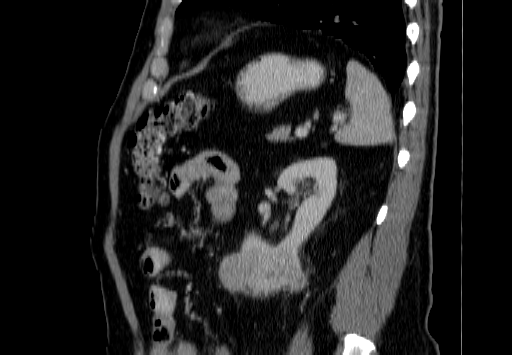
Sagittal reformat of a contrast-enhanced CT (venous phase), soft-tissue window (W 400, L 90).
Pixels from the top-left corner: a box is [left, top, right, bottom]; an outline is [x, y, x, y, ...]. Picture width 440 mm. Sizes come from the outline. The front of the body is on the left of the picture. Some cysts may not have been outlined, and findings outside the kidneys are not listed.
- Left kidney (part 1 of 4): outline [253, 230, 259, 233, 263, 237, 268, 239, 274, 246, 255, 246, 250, 249, 240, 248, 244, 236]
- Left kidney (part 2 of 4): outline [270, 207, 270, 217, 263, 225, 263, 218, 266, 214, 267, 210]
- Left kidney (part 3 of 4): 0.8 × 0.6 cm; box [271, 221, 277, 229]
- Left kidney (part 4 of 4): 8.7 cm in long axis; outline [311, 157, 331, 157, 335, 161, 337, 169, 337, 184, 332, 203, 324, 217, 299, 251, 288, 244, 278, 243, 286, 234, 285, 216, 288, 213, 290, 215, 286, 227, 289, 229, 296, 210, 289, 208, 290, 196, 282, 189, 276, 193, 276, 202, 272, 202, 271, 196, 277, 185, 278, 175, 286, 166, 298, 160, 307, 160]
- Left renal mass: 7.9 cm in long axis, mean 95 HU; outline [288, 244, 297, 251, 308, 283, 296, 293, 280, 290, 272, 296, 263, 298, 247, 296, 242, 293, 231, 293, 223, 287, 218, 269, 223, 256, 228, 253, 251, 250, 255, 247]
Tissue diagnosis of the left renal mass: clear cell RCC.